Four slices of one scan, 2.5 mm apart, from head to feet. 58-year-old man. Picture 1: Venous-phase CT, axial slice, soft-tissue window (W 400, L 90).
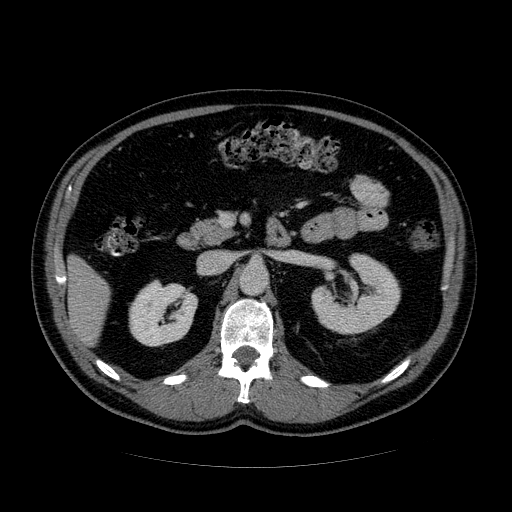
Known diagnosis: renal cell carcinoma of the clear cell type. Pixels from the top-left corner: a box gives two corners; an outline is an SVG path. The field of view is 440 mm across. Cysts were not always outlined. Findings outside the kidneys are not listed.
| Finding | Details | Position |
|---|---|---|
| Right kidney | 65 × 57 mm, mean 150 HU | outline M156 279L162 285H182L194 293L197 306L188 332L181 339L160 346H147L134 339L128 326V310L144 285Z |
| Left kidney | 79 × 68 mm | outline M355 252L362 253L386 264L394 273L401 288V298L391 316L365 332L344 334L332 331L320 324L312 308V291L326 283L325 276L339 268L353 271L348 257Z |
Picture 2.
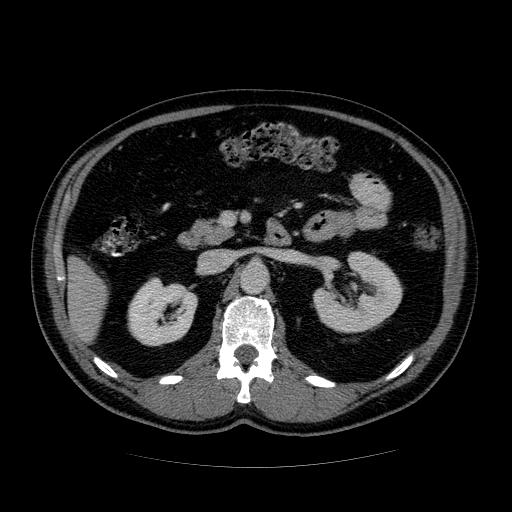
| Finding | Details | Position |
|---|---|---|
| Right kidney | 66 mm in long axis, averaging 150 HU | outline M154 277L160 278L165 285L175 283L184 285L195 293L197 304L191 325L181 339L159 346H149L135 339L129 332L127 311L134 293L148 278Z |
| Left kidney (part 1 of 2) | – | box x1=336 y1=264 x2=341 y2=270 |
| Left kidney (part 2 of 2) | 79 × 70 mm | outline M352 251L372 254L387 264L399 278L402 288L401 302L392 315L371 329L361 332H337L319 321L312 303V294L332 272L335 289L348 298L345 286L352 281L362 283L359 277L344 274L351 271L347 263L348 254Z |
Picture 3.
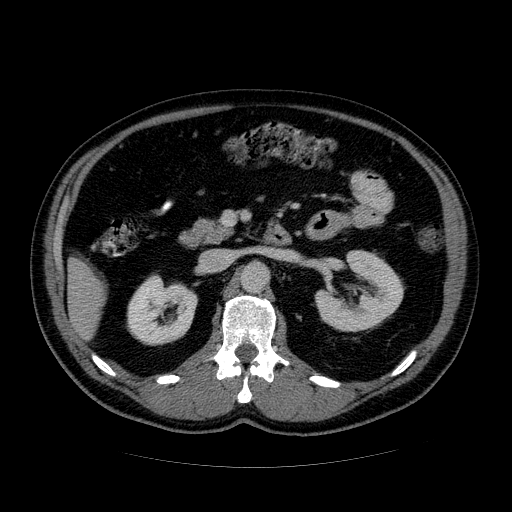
| Finding | Details | Position |
|---|---|---|
| Right kidney | 67 mm in long axis, mean 140 HU | outline M155 274L165 286L173 283L186 285L195 292L197 303L191 324L181 338L153 346L134 339L128 331L127 307L138 286Z |
| Left kidney | 78 × 70 mm | outline M348 251L372 252L383 258L401 278L403 286L401 303L390 317L372 328L356 332L334 329L320 320L314 294L324 288L325 278L331 273L334 288L348 299L343 284L367 283L360 282L348 268L334 270L340 261L346 263Z |
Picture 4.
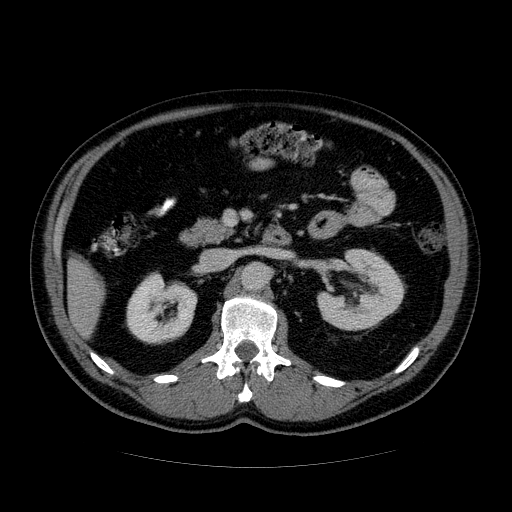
| Finding | Details | Position |
|---|---|---|
| Right kidney | 66 × 60 mm | outline M153 271L161 273L166 284L177 281L187 285L195 292L197 300L188 330L176 339L159 344L137 339L126 323L128 299L137 285Z |
| Left kidney | 77 × 70 mm | outline M358 248L373 251L385 258L400 276L405 290L399 307L378 325L358 330H344L322 318L317 295L318 292L325 290V281L330 276L329 282L334 288L333 294L344 295L347 298L351 297V290L340 283V279L342 278L361 285L359 278L346 270L333 269L340 259L343 258L344 251Z |